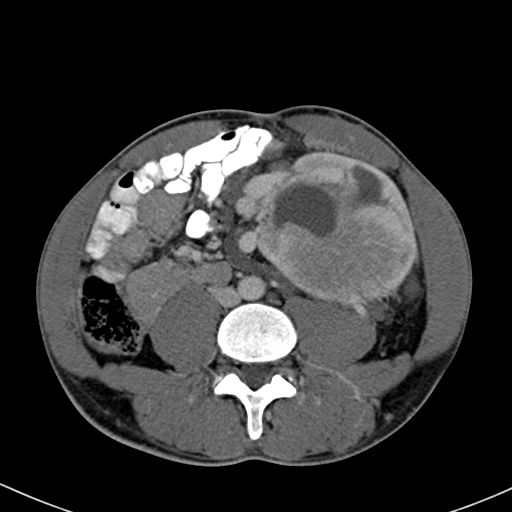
Picture 1: Contrast-enhanced CT, axial slice, soft-tissue window.
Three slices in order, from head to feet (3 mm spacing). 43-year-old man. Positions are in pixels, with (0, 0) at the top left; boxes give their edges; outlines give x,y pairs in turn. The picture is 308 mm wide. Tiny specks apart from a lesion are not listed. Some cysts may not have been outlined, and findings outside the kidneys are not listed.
The picture shows the left kidney (part 1 of 3), outline (259,240,260,242,266,244,267,247,272,245,275,251,281,255,284,262,291,269,289,277,285,276,264,257,259,248). Left kidney (part 2 of 3): outline (315,152,333,153,357,159,385,174,402,196,412,223,417,256,412,267,399,279,408,262,410,247,404,239,365,205,363,196,378,190,381,184,378,178,365,168,355,166,350,171,352,180,333,183,300,178,291,180,289,177,284,177,275,184,272,191,268,193,273,185,270,174,287,171,297,158). The left kidney (part 3 of 3) is seen (4 × 3 mm); box (left=354, top=182, right=359, bottom=187). The region outlined for the mass in the left kidney is seen; outline (359,166,369,172,369,176,372,174,378,178,380,188,363,196,362,200,369,210,408,244,407,262,399,279,409,272,399,287,379,298,361,298,344,304,314,297,295,286,288,278,292,269,272,245,267,246,260,242,258,235,260,201,284,178,325,184,352,180,351,172,353,168).
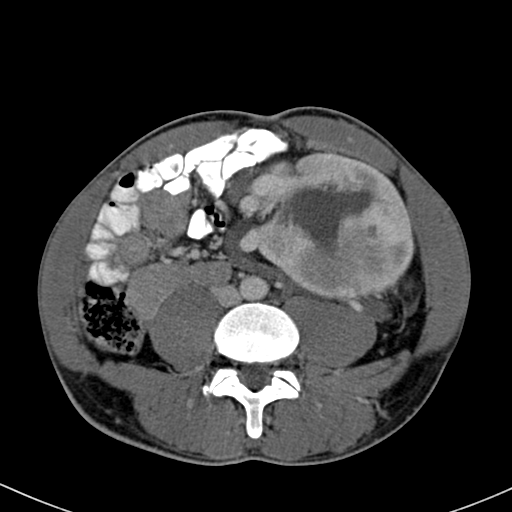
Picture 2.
The picture shows the left kidney (part 1 of 3), outline (271,218,283,242,303,243,298,256,298,271,319,292,300,286,260,252,258,226). The picture shows the left kidney (part 2 of 3), outline (315,153,338,154,367,164,388,178,402,198,414,244,409,267,388,287,380,291,375,286,374,280,385,272,395,255,392,248,384,243,374,227,353,221,359,217,365,205,360,194,339,191,330,186,297,186,284,193,275,203,271,212,263,216,259,211,264,190,260,176,279,163,293,167,300,158). The picture shows the left kidney (part 3 of 3), 5 × 3 mm; box (left=363, top=277, right=369, bottom=282). Edge of the region outlined for the mass in the left kidney: outline (304,186,331,187,339,192,360,194,364,205,359,216,353,221,374,227,384,243,392,248,394,255,385,272,373,280,379,292,341,297,326,297,313,293,319,292,318,289,304,279,298,267,303,243,284,242,274,226,272,217,275,203,285,193).
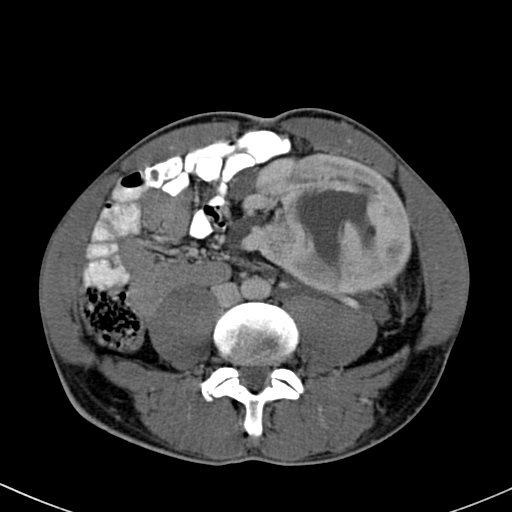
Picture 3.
The edge of the region outlined for the mass in the left kidney is seen; outline (305,189,334,191,364,199,362,215,356,215,354,209,352,217,345,222,338,236,339,278,327,272,317,274,309,269,309,263,317,254,313,242,304,237,302,231,290,227,279,217,288,203). The picture shows the left kidney (part 1 of 2), 8 × 4 mm; box (left=325, top=252, right=333, bottom=263). The left kidney (part 2 of 2) is seen (105 × 81 mm); outline (319,153,352,159,373,169,393,187,407,213,412,248,402,272,383,286,349,293,319,291,284,271,264,257,259,249,260,238,255,229,271,220,275,212,273,208,265,212,255,207,255,180,259,171,278,159,297,159).